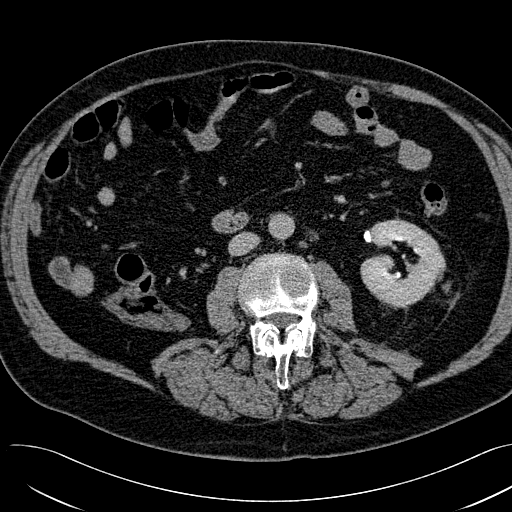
Picture 1: Axial slice of a contrast-enhanced CT (delayed phase), soft-tissue window (W 350, L 50).
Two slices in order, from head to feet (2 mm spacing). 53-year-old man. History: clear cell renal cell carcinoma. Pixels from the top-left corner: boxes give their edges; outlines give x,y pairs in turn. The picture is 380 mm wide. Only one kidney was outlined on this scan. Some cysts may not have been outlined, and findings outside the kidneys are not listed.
FINDINGS:
1. The left kidney is seen (67 × 64 mm, about 110 HU); outline (396,218,416,225,433,236,446,265,433,288,420,299,404,307,395,307,380,301,366,287,361,274,363,261,380,254,392,257,394,265,391,272,399,271,402,277,407,272,402,254,405,254,409,263,416,262,417,256,404,243,394,242,396,249,394,250,388,246,379,248,371,241,371,228,375,223).
2. The picture shows the edge of the mass in the left kidney (part 1 of 2), 5 × 3 mm; box (left=438, top=274, right=442, bottom=280).
3. The picture shows the edge of the mass in the left kidney (part 2 of 2), 6 × 3 mm; box (left=445, top=283, right=449, bottom=290).
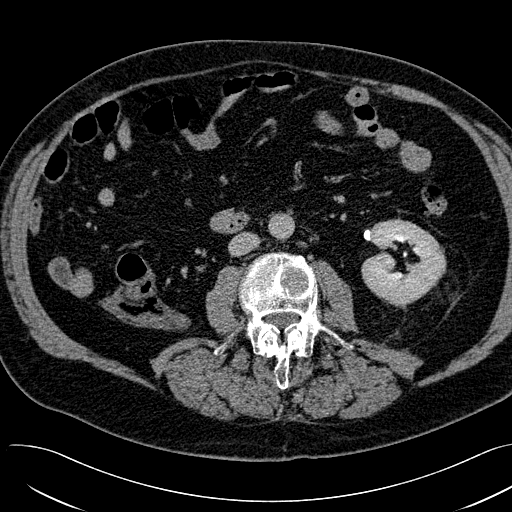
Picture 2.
FINDINGS:
1. The picture shows the left kidney (part 1 of 2), 66 mm in long axis, averaging 110 HU; outline (397,218,415,224,433,235,443,249,446,262,445,272,435,286,403,306,388,303,377,297,364,283,361,271,367,258,381,252,371,242,372,226,378,222).
2. Left kidney (part 2 of 2): 6 mm in long axis; box (left=402, top=251, right=407, bottom=258).